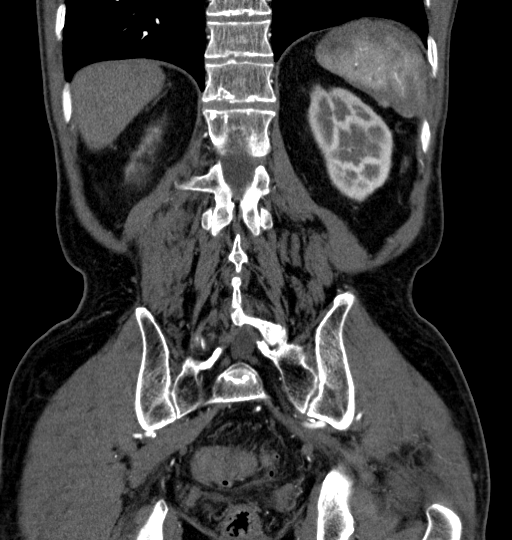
Coronal reformat of a contrast-enhanced CT (arterial phase), soft-tissue window (W 450, L 110).
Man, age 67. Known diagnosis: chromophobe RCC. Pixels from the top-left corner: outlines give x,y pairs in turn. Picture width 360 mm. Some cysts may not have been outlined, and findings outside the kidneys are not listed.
| Finding | Details | Position |
|---|---|---|
| Right kidney | about 60 HU | outline (159,127,161,133,153,151,144,153,137,160,143,168,138,178,128,179,126,167,132,160,133,153,150,128) |
| Left kidney | 87 × 51 mm | outline (315,86,326,90,340,88,352,92,377,113,391,134,393,146,388,176,362,200,343,194,328,176,324,156,308,122,310,94) |